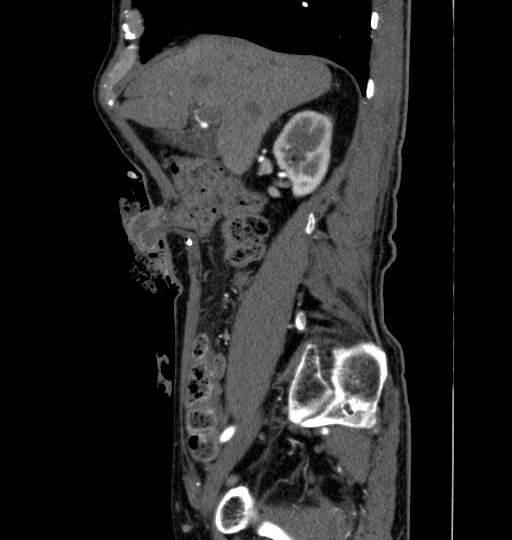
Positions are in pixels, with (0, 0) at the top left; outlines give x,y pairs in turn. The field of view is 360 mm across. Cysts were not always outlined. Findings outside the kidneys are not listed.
Right kidney: 61 × 41 mm; outline (309,110,321,113,331,120,330,157,323,177,315,189,297,195,286,182,286,178,277,174,278,167,272,151,276,137,292,116,300,111).
Contrast-enhanced CT (arterial phase), sagittal reformat, soft-tissue window (W 450, L 110).